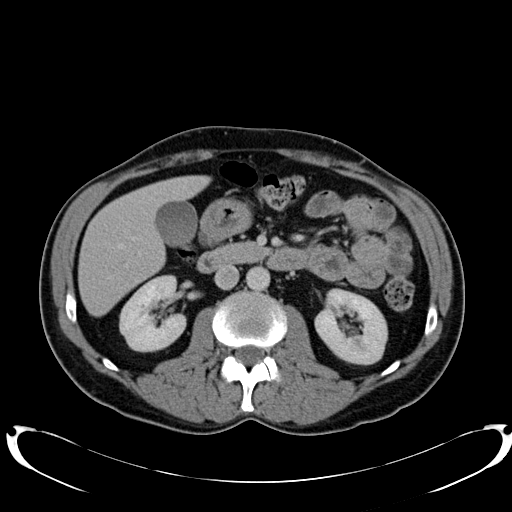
Venous-phase CT, axial slice, soft-tissue window.
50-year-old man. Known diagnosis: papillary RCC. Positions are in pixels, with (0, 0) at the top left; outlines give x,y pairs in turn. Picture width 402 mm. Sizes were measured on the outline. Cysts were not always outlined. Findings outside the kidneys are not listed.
The right kidney is seen (67 × 50 mm); outline (160,275,173,275,181,296,173,304,175,311,185,316,185,328,178,339,162,349,135,351,128,347,119,331,120,311,145,282). Left kidney: 68 × 51 mm; outline (331,288,340,288,364,296,383,314,387,325,387,339,384,351,377,361,365,365,348,362,333,354,315,331,314,318,322,309,326,294).